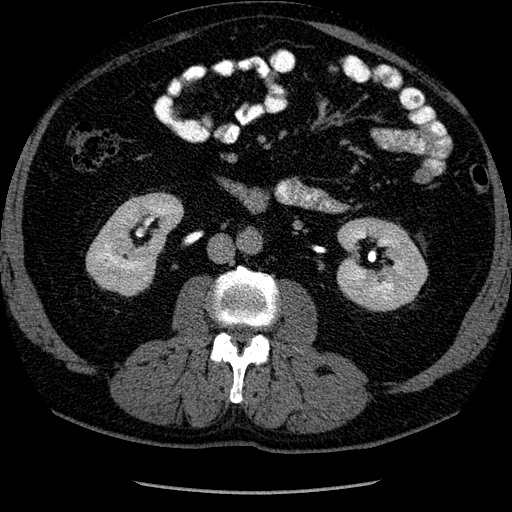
Picture 1: Delayed-phase CT, axial slice, soft-tissue window.
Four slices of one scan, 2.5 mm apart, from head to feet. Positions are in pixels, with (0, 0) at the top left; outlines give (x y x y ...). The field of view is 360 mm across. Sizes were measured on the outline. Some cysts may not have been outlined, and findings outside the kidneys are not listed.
FINDINGS:
1. Right kidney: 84 × 52 mm; outline (153 192 169 193 179 198 183 210 182 217 167 236 163 251 156 261 153 282 149 288 130 297 100 289 87 274 85 256 99 229 116 207 132 196).
2. Left kidney: 74 × 63 mm; outline (374 218 394 223 406 231 425 260 428 270 426 281 414 301 395 309 375 311 359 306 344 297 336 278 339 264 348 255 337 238 338 230 342 225 355 219).
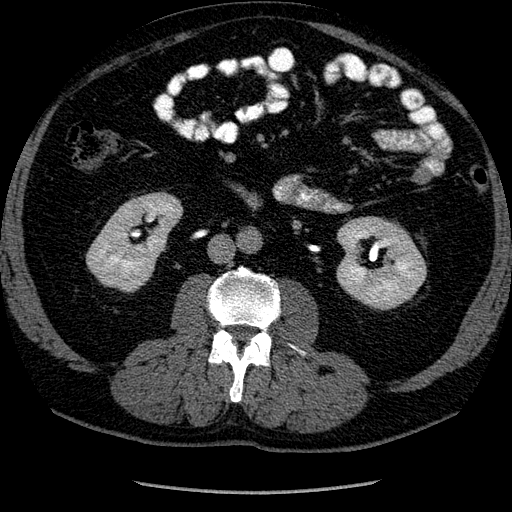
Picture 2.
FINDINGS:
1. The right kidney is seen (82 mm in long axis); outline (151 192 164 192 175 196 182 207 182 214 168 235 165 250 157 258 149 281 131 293 99 284 86 267 85 254 116 208 133 196).
2. The left kidney is seen (72 × 61 mm); outline (362 216 376 216 399 225 407 231 427 267 425 281 412 300 394 308 374 309 351 299 341 288 336 271 345 253 337 240 337 233 348 221).
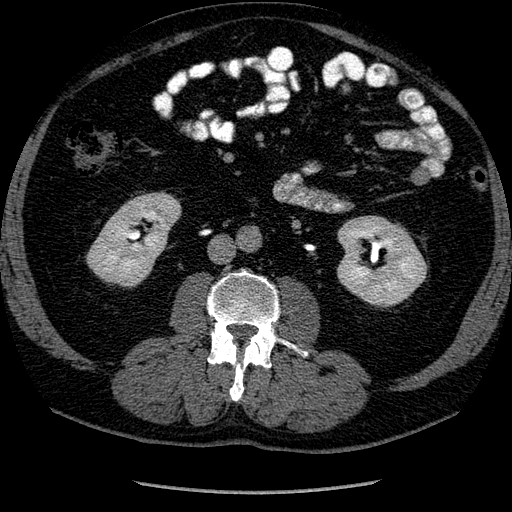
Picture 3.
FINDINGS:
1. The right kidney is seen (80 × 49 mm); outline (162 191 177 198 180 206 179 218 167 234 164 250 156 259 153 269 141 284 131 288 103 283 88 268 85 259 86 253 103 225 128 199 144 193).
2. Left kidney: 71 × 59 mm; outline (377 215 404 227 427 263 425 279 409 297 391 306 379 307 359 299 340 284 337 276 337 267 344 253 337 235 343 223 358 216).
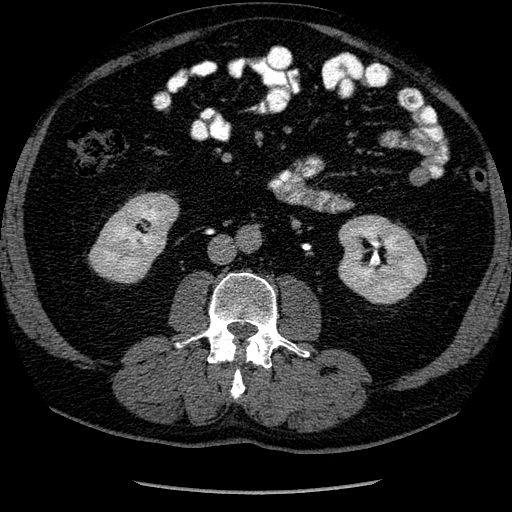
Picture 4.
FINDINGS:
1. The right kidney is seen (78 × 47 mm); outline (145 192 162 192 176 199 179 212 167 231 163 250 140 281 131 284 111 282 99 276 88 265 87 254 103 224 129 197).
2. The left kidney is seen (70 × 57 mm); outline (380 215 409 232 426 262 427 271 422 281 404 299 391 304 371 303 343 284 339 277 338 268 344 252 338 232 342 224 356 216).